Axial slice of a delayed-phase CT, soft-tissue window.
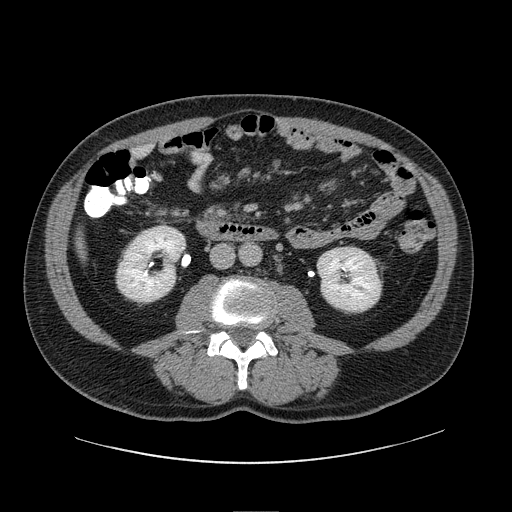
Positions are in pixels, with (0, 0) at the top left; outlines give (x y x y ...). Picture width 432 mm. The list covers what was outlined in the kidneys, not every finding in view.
- Right kidney: 74 × 52 mm; outline (158 225 176 228 184 236 186 246 182 263 175 263 176 279 171 291 162 298 145 304 126 299 116 287 115 276 118 262 123 259 122 252 126 244 145 229)
- Left kidney: 63 × 55 mm; outline (350 245 369 253 375 260 382 282 378 302 360 313 348 314 331 307 321 295 321 278 316 273 316 261 322 252 334 247)